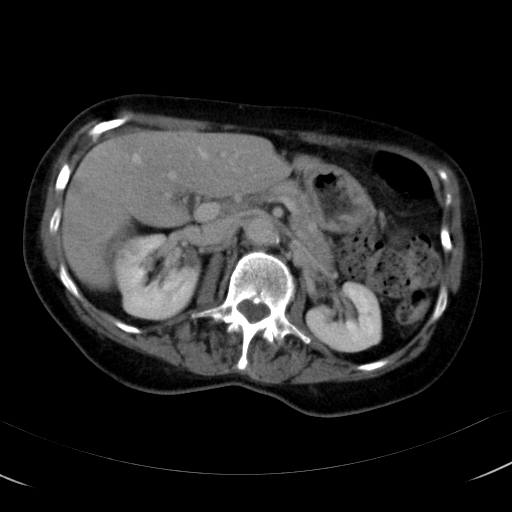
Venous-phase CT, axial slice, soft-tissue window (W 450, L 110).
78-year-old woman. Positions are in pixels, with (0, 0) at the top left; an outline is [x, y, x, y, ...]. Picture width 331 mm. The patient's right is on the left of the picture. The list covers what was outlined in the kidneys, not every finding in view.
The edge of the mass in the right kidney is seen (2.0 × 1.5 cm); outline [131, 238, 138, 248, 137, 254, 130, 255, 127, 259, 114, 263, 112, 261, 111, 256, 111, 249, 117, 242, 124, 239]. The picture shows the right kidney, 6.0 × 5.6 cm; outline [141, 234, 167, 235, 194, 252, 200, 262, 200, 273, 193, 296, 185, 308, 172, 317, 160, 320, 137, 318, 123, 309, 121, 293, 116, 286, 114, 264, 137, 255, 139, 248, 131, 238]. Left kidney: 5.2 × 4.7 cm; outline [348, 281, 367, 286, 374, 293, 382, 321, 382, 338, 379, 343, 351, 353, 339, 352, 315, 337, 305, 318, 306, 312, 318, 300, 331, 304, 330, 299, 324, 297, 328, 290].